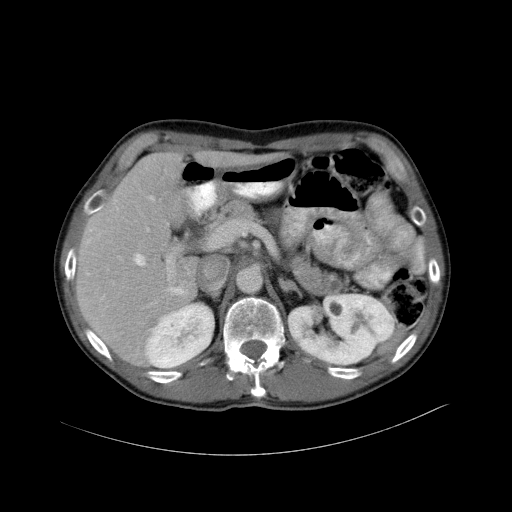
Picture 1: Venous-phase CT, axial slice, soft-tissue window (W 400, L 90).
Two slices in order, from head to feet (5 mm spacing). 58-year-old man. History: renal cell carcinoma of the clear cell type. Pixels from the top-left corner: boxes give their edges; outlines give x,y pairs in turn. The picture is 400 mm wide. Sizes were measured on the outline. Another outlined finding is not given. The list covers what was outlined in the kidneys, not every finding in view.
FINDINGS:
1. The outer part of the right renal cyst is seen (0.7 cm in long axis); box (left=150, top=319, right=157, bottom=326).
2. Right kidney: 6.5 × 4.2 cm; outline (195,301,202,301,210,306,214,318,214,328,208,347,176,367,158,368,149,364,145,354,145,341,149,328,157,324,158,317).
3. The picture shows a cyst in the upper pole of the left kidney, 1.2 × 1.0 cm; outline (333,301,340,303,342,307,339,315,333,315,329,309,330,303).
4. The picture shows the left kidney, 8.4 × 5.7 cm; outline (356,293,379,300,395,319,393,333,388,340,378,344,369,357,354,364,331,364,307,353,289,330,288,315,293,308,312,302,321,302,329,295).
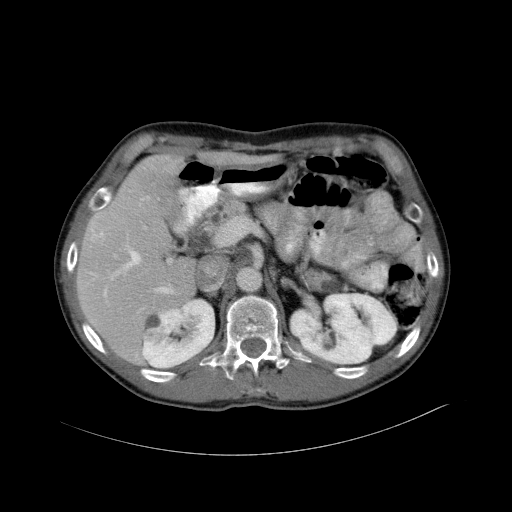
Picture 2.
FINDINGS:
1. The picture shows a right renal cyst, 1.4 cm in long axis; outline (154,313,159,316,160,321,159,325,155,327,147,328,145,325,145,321,147,316).
2. Right kidney: 6.8 × 4.6 cm; outline (194,299,208,301,215,320,214,334,210,343,198,353,171,368,150,366,142,353,143,337,146,329,159,326,161,320,157,313,180,307).
3. The picture shows the left kidney, 8.5 × 5.6 cm; outline (330,294,366,294,379,300,395,316,396,332,390,342,373,348,367,360,357,364,336,364,302,348,290,330,289,321,292,312,314,302,321,303).